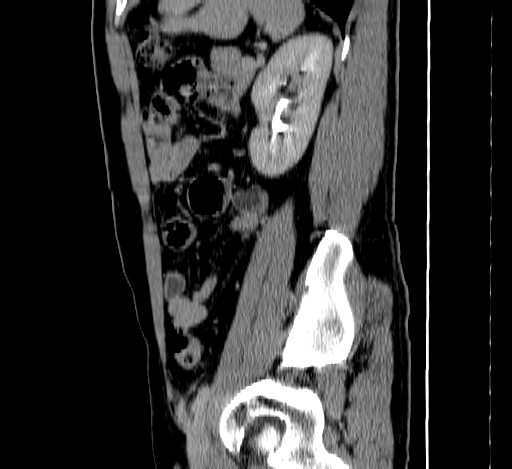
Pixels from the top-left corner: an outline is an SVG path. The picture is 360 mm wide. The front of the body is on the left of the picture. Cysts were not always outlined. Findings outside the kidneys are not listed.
The picture shows the left kidney, 109 mm in long axis; outline M305 32H319L330 37L333 51L332 66L313 133L301 159L290 169L276 177H266L253 166L248 150V139L258 122L251 97L255 79L278 47L287 40Z.
Contrast-enhanced CT (delayed phase), sagittal reformat, soft-tissue window (W 300, L 70).